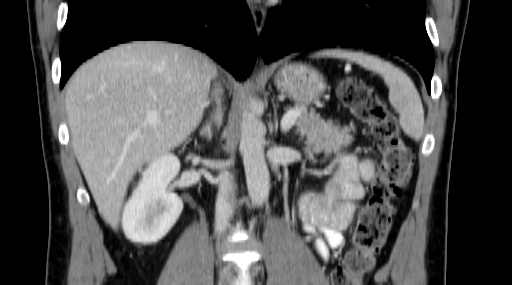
Coronal reformat of a contrast-enhanced CT, soft-tissue window (W 360, L 60).
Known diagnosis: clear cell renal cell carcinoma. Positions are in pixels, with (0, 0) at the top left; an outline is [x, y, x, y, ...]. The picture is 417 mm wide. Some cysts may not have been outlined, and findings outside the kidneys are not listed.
- Right kidney: 81 × 44 mm; outline [166, 153, 173, 153, 178, 157, 180, 168, 168, 188, 181, 199, 180, 214, 166, 235, 154, 244, 135, 244, 126, 238, 122, 229, 123, 206, 146, 165]
- Left kidney: 13 × 8 mm; outline [327, 190, 330, 190, 334, 194, 334, 201, 332, 204, 330, 204, 325, 199, 324, 195]